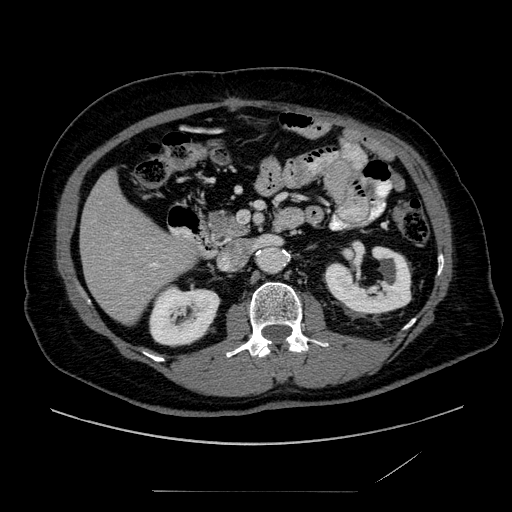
Picture 1: Axial slice of a contrast-enhanced CT, soft-tissue window.
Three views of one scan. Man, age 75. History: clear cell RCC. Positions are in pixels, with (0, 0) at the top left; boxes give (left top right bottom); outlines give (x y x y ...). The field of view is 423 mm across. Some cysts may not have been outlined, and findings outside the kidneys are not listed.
FINDINGS:
1. The picture shows the right kidney, 65 × 50 mm; outline (171 285 182 291 194 288 214 291 220 300 215 316 204 335 191 343 175 346 154 341 149 328 153 301 160 291).
2. Left kidney: outline (379 246 403 255 410 272 411 297 406 305 379 313 352 310 330 293 326 284 325 272 330 264 340 263 352 269 355 259 359 259 360 284 368 287 376 281 383 281 391 286 396 280 393 258 378 260 372 256 371 251).
3. Left renal cyst: 23 mm in long axis; outline (387 258 393 258 395 264 395 281 391 285 389 285 383 280 383 275 379 270 380 260).
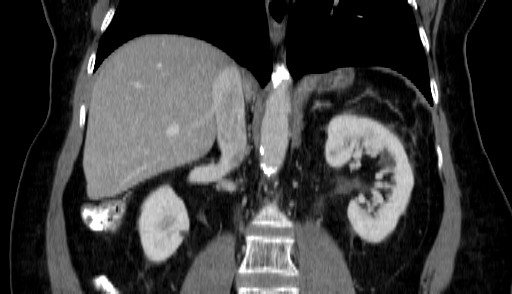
Picture 2: Coronal reformat of a contrast-enhanced CT, soft-tissue window.
FINDINGS:
1. The right kidney is seen (66 × 43 mm); outline (161 185 169 185 185 206 189 229 179 231 182 240 174 254 160 263 154 263 143 253 138 222 145 197).
2. A right renal cyst is seen (9 × 8 mm); box (179 230 189 238).
3. Left kidney: outline (344 112 365 115 395 134 403 145 413 173 413 185 405 211 392 232 374 244 365 241 355 232 347 209 352 197 359 192 358 185 373 184 375 174 381 167 391 170 396 161 388 152 383 151 376 157 362 155 360 165 356 169 352 160 337 169 327 163 325 156 327 127 334 115).
4. The picture shows a left renal cyst, 16 × 12 mm; outline (382 152 388 152 395 162 393 168 386 169 380 166 379 161).
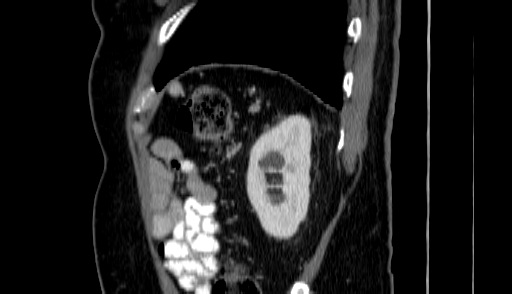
Picture 3: Sagittal reformat of a contrast-enhanced CT, soft-tissue window (W 400, L 90).
FINDINGS:
1. The picture shows a left renal cyst, 23 × 15 mm; outline (270 152 277 152 284 158 285 162 284 166 279 169 275 169 271 166 267 169 264 169 258 166 258 161).
2. Left kidney: 106 × 53 mm; outline (298 113 310 122 308 208 304 220 290 238 275 238 261 227 247 193 250 152 261 134 288 115).
In three dimensions the left renal cyst is 23 × 15 mm across and 18 mm from top to bottom, with a volume near 2.4 mL.